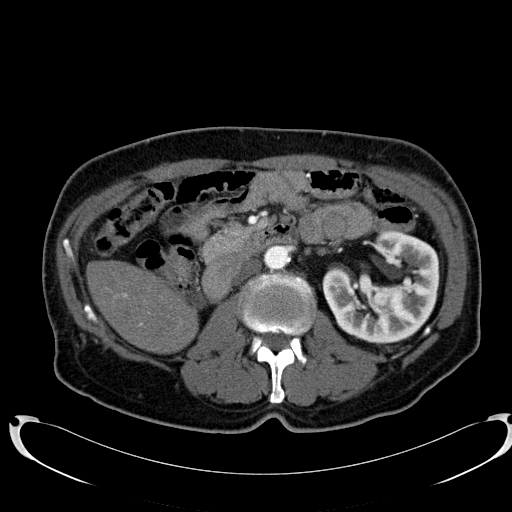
Picture 1: Axial slice of a contrast-enhanced CT (arterial phase), soft-tissue window (W 400, L 90).
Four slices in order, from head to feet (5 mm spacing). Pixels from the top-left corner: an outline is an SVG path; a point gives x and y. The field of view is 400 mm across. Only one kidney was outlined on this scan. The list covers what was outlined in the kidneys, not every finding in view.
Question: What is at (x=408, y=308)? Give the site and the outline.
Answer: Left kidney, 9.6 × 7.3 cm; outline M395 231L420 239L436 251L438 257L439 283L430 314L414 334L395 342L376 343L349 334L337 323L325 299L323 279L327 271L334 268H341L357 279L365 266L373 283L379 285L400 283L405 273L391 278L386 275L377 265V261L382 257L374 247L378 234Z.
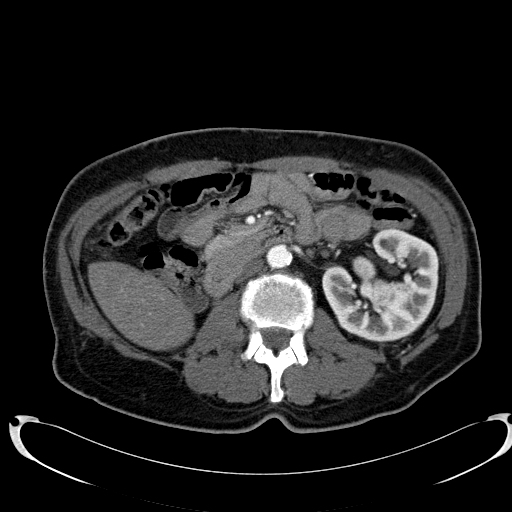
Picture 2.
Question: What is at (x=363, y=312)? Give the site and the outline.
Answer: Left kidney, 9.5 × 7.6 cm; outline M397 229L420 238L436 252L438 280L435 299L426 318L412 333L394 340L374 341L351 333L341 326L325 298L322 278L326 269L341 266L348 270L354 281L359 283L360 278L354 273L351 262L357 256L372 259L377 276L387 281H400L406 272L412 273L413 270L408 267L399 269L396 275H389L384 267L385 262L373 249V237L376 232Z.
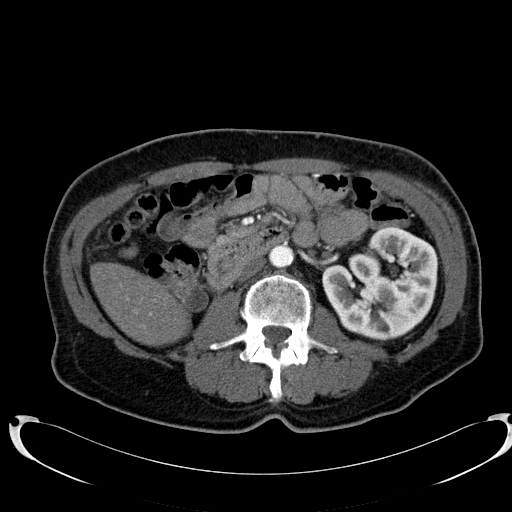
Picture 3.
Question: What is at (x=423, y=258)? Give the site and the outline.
Answer: Left kidney, 9.3 cm in long axis; outline M384 228H399L422 239L434 249L437 257L434 297L425 316L411 330L394 338L374 339L351 331L341 324L326 297L322 277L325 269L330 266L348 267L349 257L367 251L375 231Z.
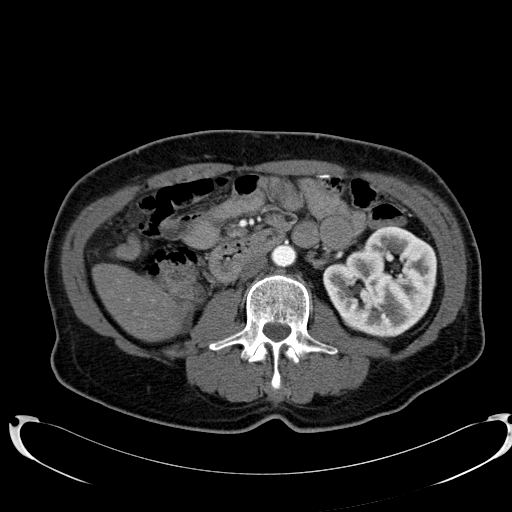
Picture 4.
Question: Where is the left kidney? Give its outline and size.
Answer: Outline M402 228L428 243L436 256L435 285L426 311L416 323L395 336H377L350 327L344 322L327 294L323 280L325 269L332 264L343 262L352 252L362 249L368 238L377 229Z, 9.1 × 8.2 cm.